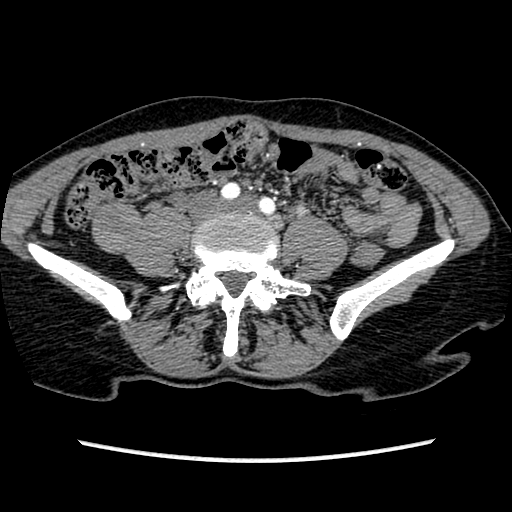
Picture 1: Axial slice of an arterial-phase CT, soft-tissue window (W 350, L 50).
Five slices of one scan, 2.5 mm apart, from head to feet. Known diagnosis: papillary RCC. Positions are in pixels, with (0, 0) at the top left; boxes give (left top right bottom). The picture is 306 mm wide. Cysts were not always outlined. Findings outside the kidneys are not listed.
Tumor in the lower pole of the right kidney: 34 × 30 mm, about 60 HU; box (91 199 141 254).
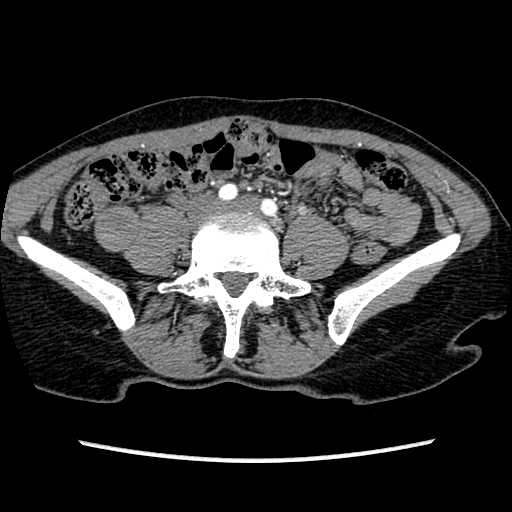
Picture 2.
A tumor in the lower pole of the right kidney is seen (30 × 27 mm, averaging 60 HU); box (95 206 138 251).
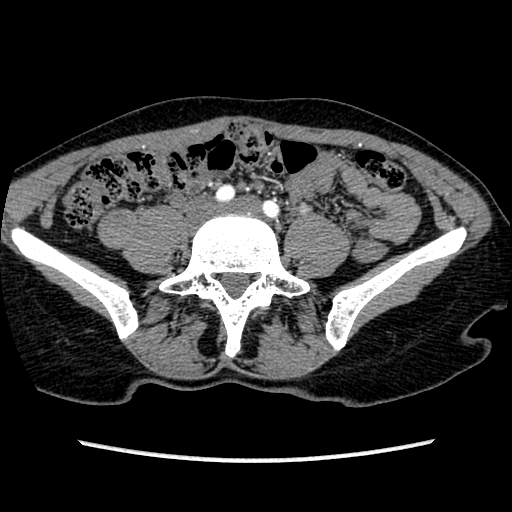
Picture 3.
The picture shows the edge of the tumor in the lower pole of the right kidney, 27 × 23 mm; box (98 208 137 249).
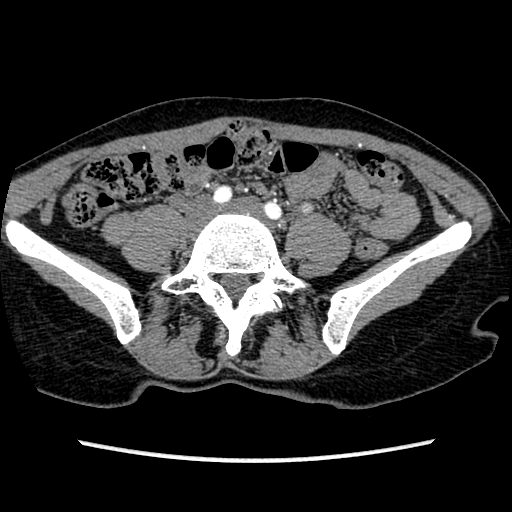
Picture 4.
The picture shows the outer part of the tumor in the lower pole of the right kidney, 23 mm in long axis; box (100 212 134 246).
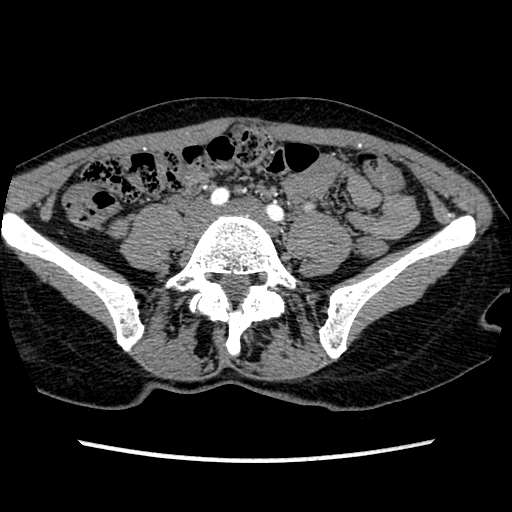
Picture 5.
The picture shows the edge of the tumor in the lower pole of the right kidney, 14 × 10 mm; box (108 219 128 236).